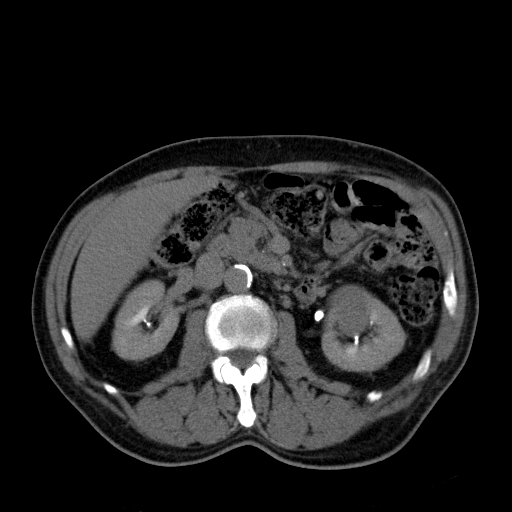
Picture 1: Axial slice of a delayed-phase CT, soft-tissue window.
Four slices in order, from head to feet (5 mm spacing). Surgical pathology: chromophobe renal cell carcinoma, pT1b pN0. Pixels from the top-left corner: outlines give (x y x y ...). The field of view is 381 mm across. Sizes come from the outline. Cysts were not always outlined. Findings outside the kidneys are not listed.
Right kidney: 65 × 46 mm; outline (148 279 157 279 163 283 178 306 180 312 177 327 171 339 160 353 139 361 123 359 112 348 116 314 128 291). Left renal mass: 40 mm in long axis; outline (347 284 355 284 363 287 373 295 370 321 366 330 360 333 346 336 338 332 329 319 327 303 329 296 338 287). Left kidney: outline (373 295 396 315 406 336 403 348 383 367 371 372 342 370 331 364 323 352 320 333 327 314 338 332 346 337 364 332 371 321).
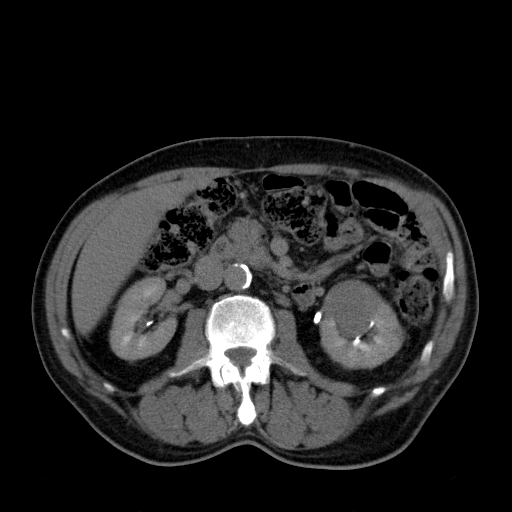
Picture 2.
Right kidney: 68 × 48 mm; outline (146 276 159 276 165 281 175 306 175 331 156 354 134 361 120 358 111 350 109 341 116 304 125 289 137 280). Left renal mass: 46 × 43 mm; outline (355 278 373 286 382 300 369 330 346 338 327 319 322 307 333 285). The picture shows the left kidney, outline (383 299 386 300 404 331 404 339 398 352 370 369 346 369 333 362 320 344 318 324 324 314 341 336 350 339 369 330).
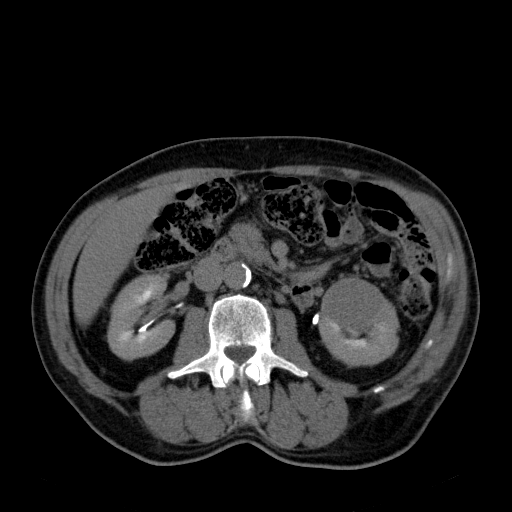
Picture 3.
The right kidney is seen (70 mm in long axis); outline (145 273 160 274 167 279 165 291 170 292 171 297 169 304 173 309 171 316 174 332 167 344 154 354 129 361 124 360 112 352 106 337 111 305 120 289 132 279). A left renal mass is seen (54 mm in long axis); outline (351 275 375 285 391 305 385 309 384 321 370 332 347 337 335 325 323 319 320 305 332 283). The picture shows the left kidney, outline (387 299 391 302 396 311 399 329 398 345 391 357 371 366 350 367 334 359 322 344 317 326 320 318 335 325 344 337 355 338 369 332 384 321 386 309 391 305).
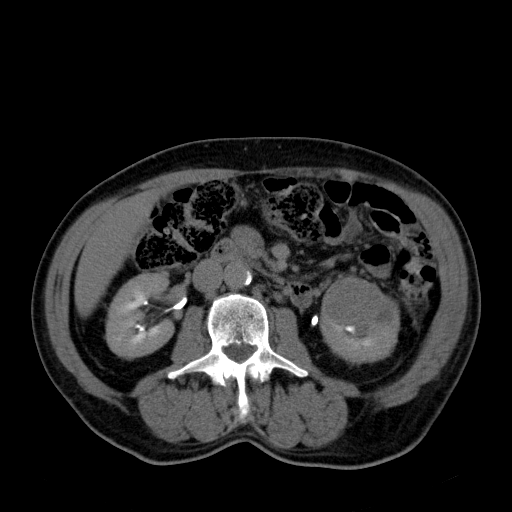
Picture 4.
The picture shows the right kidney, 72 mm in long axis; outline (165 272 168 275 172 297 174 330 171 337 150 354 130 360 119 357 109 348 105 338 108 308 123 283 140 273). Left kidney: outline (399 317 397 342 393 352 384 359 371 363 351 364 337 357 324 343 319 329 321 318 323 323 340 332 360 340 375 337 397 325). The picture shows a left renal mass, 60 × 44 mm; outline (352 275 375 283 383 293 397 301 398 323 375 336 353 338 322 322 320 309 324 294 338 278).